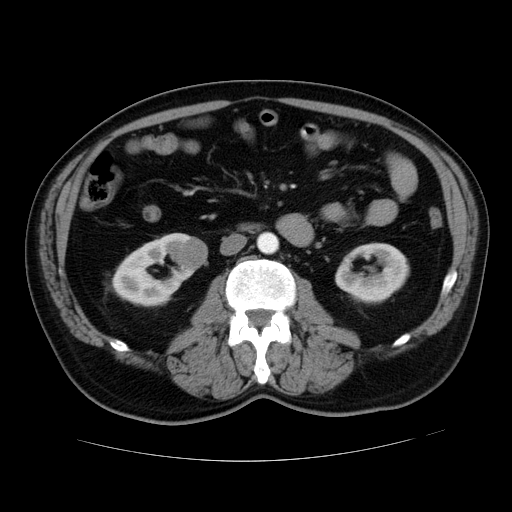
Contrast-enhanced CT, axial slice, soft-tissue window.
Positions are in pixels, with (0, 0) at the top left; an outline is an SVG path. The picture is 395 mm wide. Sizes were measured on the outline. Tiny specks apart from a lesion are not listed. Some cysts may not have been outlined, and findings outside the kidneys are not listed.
The right kidney is seen; outline M179 232L192 236L173 250V261L166 255L163 264L154 263L147 268L158 279L169 276L170 266L194 270L165 303L154 306L139 305L123 299L115 292L112 285L113 276L118 266L132 251L166 234Z. Region outlined for the tumor in the lower pole of the right kidney: outline M191 237H195L203 241L207 250L206 261L193 270L182 269L173 260L172 253L180 243Z. The picture shows the left kidney, 59 × 46 mm; outline M370 243L393 246L405 257L409 269L399 290L382 301L370 303L354 299L335 281V273L343 257L355 248Z.
Pathology of the tumor in the lower pole of the right kidney: papillary renal cell carcinoma.